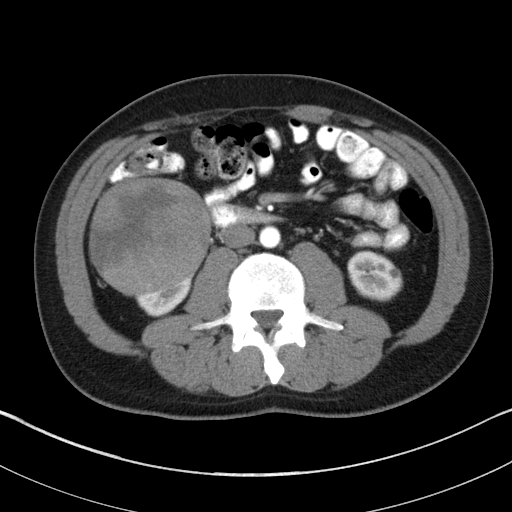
Picture 1: Arterial-phase CT, axial slice, soft-tissue window (W 400, L 50).
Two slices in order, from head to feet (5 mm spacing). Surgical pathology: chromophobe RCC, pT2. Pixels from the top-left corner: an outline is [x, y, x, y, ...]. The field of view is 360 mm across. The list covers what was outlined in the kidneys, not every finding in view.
- Mass in the right kidney: 91 × 85 mm, about 50 HU; outline [161, 178, 181, 182, 201, 197, 208, 212, 210, 241, 201, 263, 192, 277, 169, 289, 135, 297, 117, 290, 104, 281, 90, 255, 91, 224, 99, 197, 115, 184, 130, 179]
- Right kidney: about 135 HU; outline [191, 278, 186, 298, 163, 315, 147, 315, 135, 299, 136, 296, 172, 289, 184, 280]
- Left kidney: 42 × 31 mm, mean 115 HU; outline [369, 251, 385, 257, 393, 263, 395, 267, 388, 273, 392, 278, 401, 276, 400, 289, 386, 300, 372, 299, 358, 293, 351, 282, 348, 270, 348, 262, 356, 253]
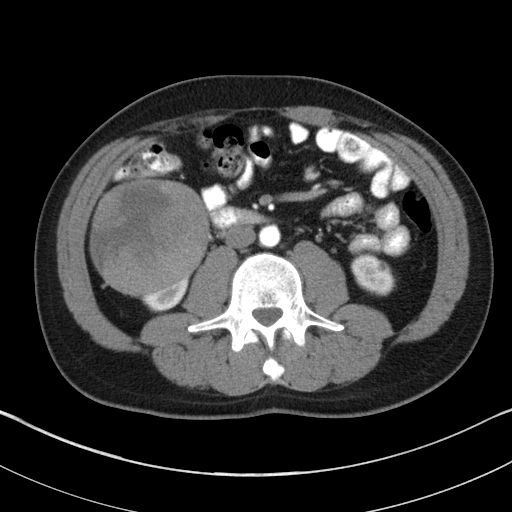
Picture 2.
- Mass in the right kidney: 90 mm in long axis, about 50 HU; outline [160, 179, 180, 182, 197, 193, 207, 214, 210, 237, 201, 262, 190, 277, 140, 298, 107, 284, 95, 266, 90, 250, 93, 217, 102, 194, 127, 181]
- Right kidney: about 135 HU; outline [189, 278, 185, 294, 177, 305, 169, 309, 152, 311, 141, 300, 145, 295, 171, 288, 182, 280]
- Left kidney: 36 × 25 mm, averaging 130 HU; outline [368, 254, 385, 261, 395, 279, 393, 289, 386, 294, 377, 294, 359, 287, 355, 281, 351, 269, 351, 263, 354, 257]